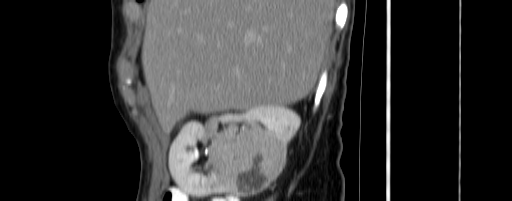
TECHNIQUE: Contrast-enhanced CT, sagittal reformat, soft-tissue window.
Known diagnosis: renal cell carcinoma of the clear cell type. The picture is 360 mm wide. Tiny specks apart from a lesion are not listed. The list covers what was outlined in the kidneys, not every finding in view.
FINDINGS:
1. The right kidney is seen.
2. A tumor in the right kidney is seen (5.7 × 4.8 cm).